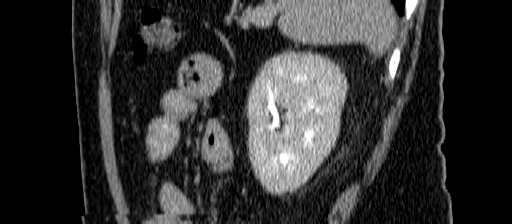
Delayed-phase CT, sagittal reformat, soft-tissue window (W 360, L 60).
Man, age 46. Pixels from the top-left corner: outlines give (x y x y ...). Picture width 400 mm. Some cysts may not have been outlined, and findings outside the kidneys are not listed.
The picture shows the left kidney, 11.8 × 7.8 cm, averaging 130 HU; outline (284 51 324 54 342 67 348 88 340 115 338 137 333 149 305 184 296 191 270 194 255 178 248 155 249 123 246 107 250 87 262 64 275 54).